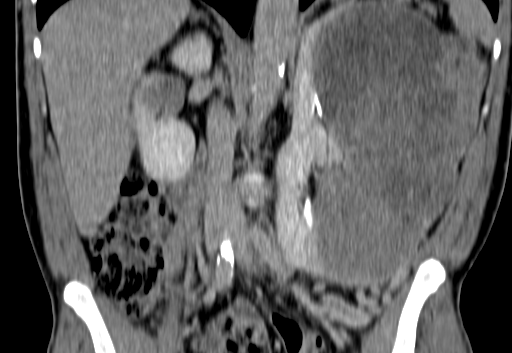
Coronal reformat of a delayed-phase CT, soft-tissue window.
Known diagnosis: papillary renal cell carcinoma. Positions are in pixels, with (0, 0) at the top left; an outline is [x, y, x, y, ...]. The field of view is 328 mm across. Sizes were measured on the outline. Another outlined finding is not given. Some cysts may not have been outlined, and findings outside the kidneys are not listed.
Right kidney (part 1 of 2): outline [152, 71, 164, 74, 145, 87, 141, 94, 143, 103, 158, 117, 175, 117, 190, 127, 194, 138, 190, 168, 176, 182, 158, 183, 145, 177, 131, 116, 132, 97, 138, 81]. Right kidney (part 2 of 2): 29 × 27 mm; outline [200, 33, 205, 34, 210, 40, 211, 62, 203, 75, 192, 77, 178, 70, 176, 66, 173, 65, 170, 54, 179, 40, 187, 36]. The picture shows the left kidney, outline [304, 33, 308, 33, 309, 38, 309, 81, 319, 103, 321, 121, 329, 140, 329, 159, 320, 168, 311, 170, 306, 184, 309, 200, 307, 244, 313, 259, 312, 272, 296, 268, 284, 261, 275, 240, 275, 207, 279, 191, 276, 176, 277, 156, 290, 133, 296, 59].